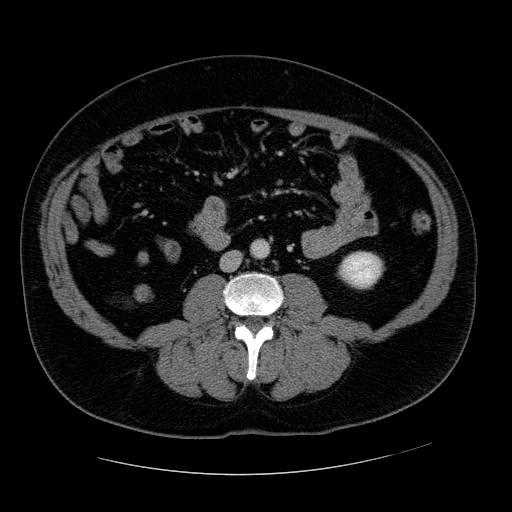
Picture 1: Axial slice of a contrast-enhanced CT, soft-tissue window (W 400, L 90).
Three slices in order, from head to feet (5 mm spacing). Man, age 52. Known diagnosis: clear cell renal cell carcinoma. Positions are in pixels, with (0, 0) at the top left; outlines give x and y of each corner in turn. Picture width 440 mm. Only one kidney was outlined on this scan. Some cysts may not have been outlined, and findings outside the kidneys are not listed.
FINDINGS: Left kidney: 4.4 × 3.6 cm; <outline>372 251 384 260 385 270 372 288 357 290 336 277 338 265 342 258 350 252</outline>.
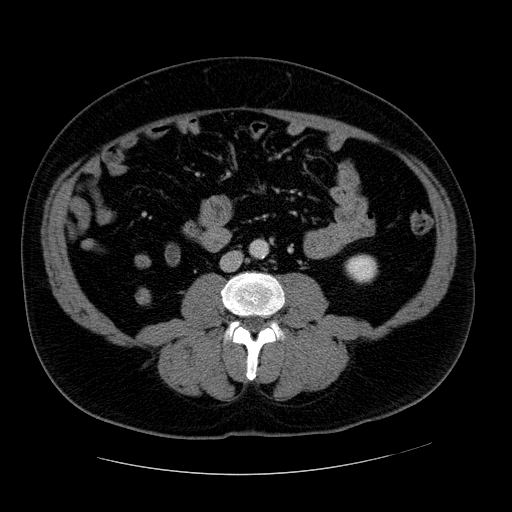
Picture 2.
FINDINGS: The left kidney is seen (3.1 × 2.7 cm); <outline>360 253 372 256 376 258 378 264 378 272 370 283 360 284 355 283 346 276 344 270 344 263 347 258</outline>.
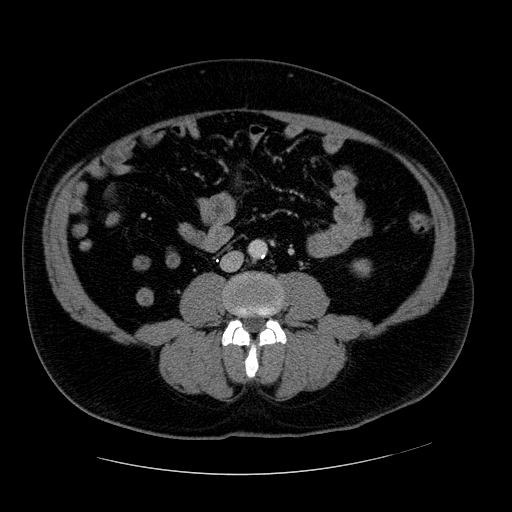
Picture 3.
FINDINGS: Left kidney: 2.0 × 1.7 cm, about 45 HU; <outline>365 258 371 262 372 270 370 271 369 276 360 277 352 271 350 266 354 259</outline>.